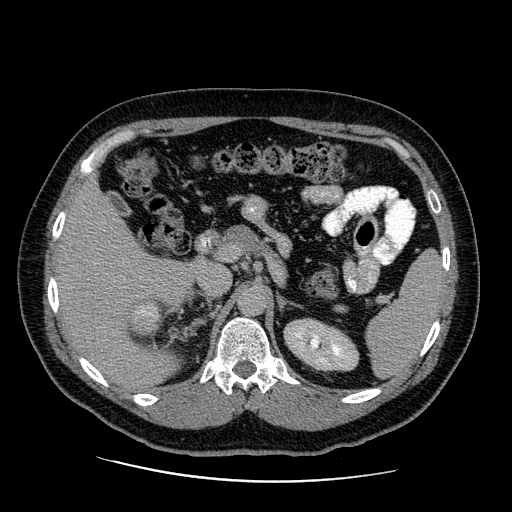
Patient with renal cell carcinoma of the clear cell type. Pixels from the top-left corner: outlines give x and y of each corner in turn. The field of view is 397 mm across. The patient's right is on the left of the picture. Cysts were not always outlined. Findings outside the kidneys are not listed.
- Edge of the region outlined for the tumor in the right kidney: <outline>137 318 152 318 157 325 155 330 148 335 138 335 133 332 133 320</outline>
- Right kidney: 25 mm in long axis, mean 120 HU; <outline>143 303 153 303 158 305 161 311 160 319 157 324 152 317 138 317 133 319 132 324 132 313 134 307</outline>
- Left kidney: 64 × 36 mm, mean 125 HU; <outline>303 318 314 319 334 327 355 345 358 352 358 362 354 369 348 370 313 369 298 359 285 344 283 337 284 327 293 320</outline>
Axial slice of a contrast-enhanced CT (delayed phase), soft-tissue window (W 360, L 60).